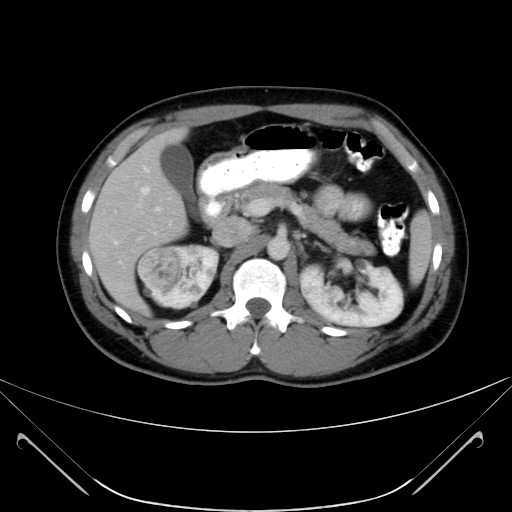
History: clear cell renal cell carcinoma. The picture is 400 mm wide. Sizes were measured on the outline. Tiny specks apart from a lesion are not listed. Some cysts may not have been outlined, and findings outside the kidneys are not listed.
The picture shows a mass in the upper pole of the right kidney, 4.2 cm in long axis. The right kidney is seen. The picture shows a right renal cyst, 0.8 cm in long axis. The left kidney is seen (8.5 cm in long axis).
Axial slice of a contrast-enhanced CT (venous phase), soft-tissue window.